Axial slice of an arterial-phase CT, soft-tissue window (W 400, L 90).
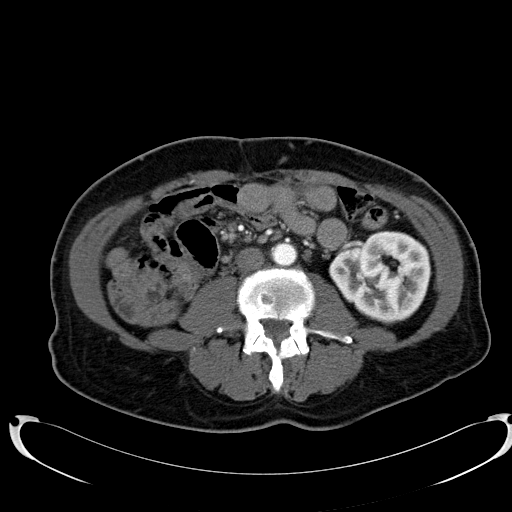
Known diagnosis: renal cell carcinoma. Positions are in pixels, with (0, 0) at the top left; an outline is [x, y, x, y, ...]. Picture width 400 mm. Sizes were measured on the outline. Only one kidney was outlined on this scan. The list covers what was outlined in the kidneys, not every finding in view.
FINDINGS: The picture shows the left kidney, 8.0 cm in long axis; outline [384, 230, 403, 232, 420, 241, 428, 252, 430, 266, 427, 288, 419, 308, 407, 319, 393, 323, 383, 323, 361, 313, 343, 297, 328, 270, 337, 253, 360, 247, 369, 235].